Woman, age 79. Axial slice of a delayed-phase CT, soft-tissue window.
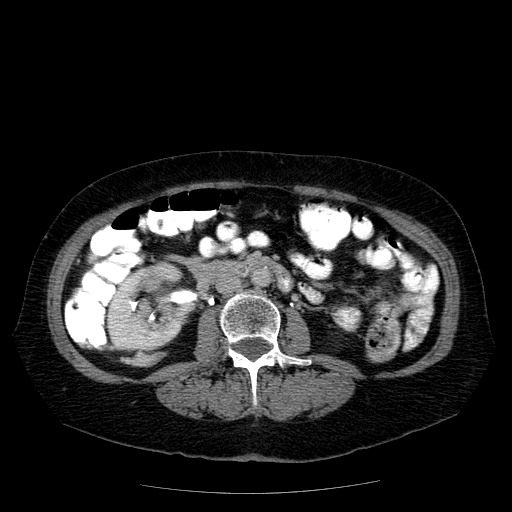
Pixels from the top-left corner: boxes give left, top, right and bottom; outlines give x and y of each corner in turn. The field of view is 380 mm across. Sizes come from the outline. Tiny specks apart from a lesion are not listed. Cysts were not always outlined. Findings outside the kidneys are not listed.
Right kidney: 76 × 56 mm; <outline>166 263 176 267 180 273 180 280 176 286 177 300 184 314 184 322 179 332 169 343 154 350 116 350 110 341 107 320 108 308 119 285 132 273 144 267</outline>. Edge of the mass in the right kidney: 8 × 7 mm; <box>155 281 165 289</box>.